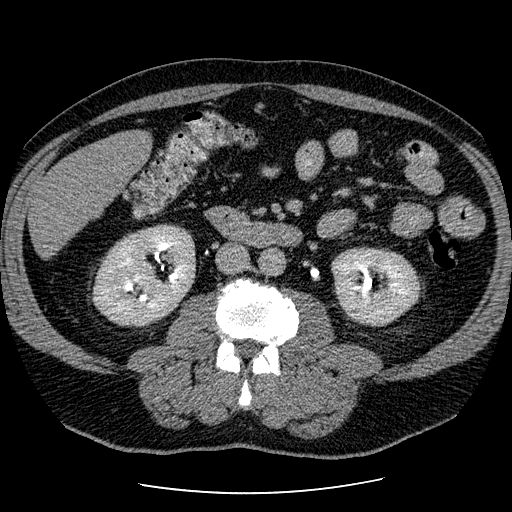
Picture 1: Axial slice of a delayed-phase CT, soft-tissue window.
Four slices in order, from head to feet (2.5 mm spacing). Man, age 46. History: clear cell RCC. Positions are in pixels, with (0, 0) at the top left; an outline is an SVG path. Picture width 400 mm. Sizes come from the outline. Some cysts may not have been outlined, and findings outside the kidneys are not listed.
FINDINGS:
1. Right kidney: 94 × 70 mm; outline M161 224L178 226L188 231L194 243L195 276L189 291L171 313L147 325L129 326L113 323L97 310L92 299L95 277L103 258L116 241L139 229Z.
2. The picture shows the left kidney, 75 mm in long axis; outline M367 247L386 249L402 255L419 277L418 300L396 320L384 325L358 323L349 319L334 290L331 264L337 254L349 249Z.
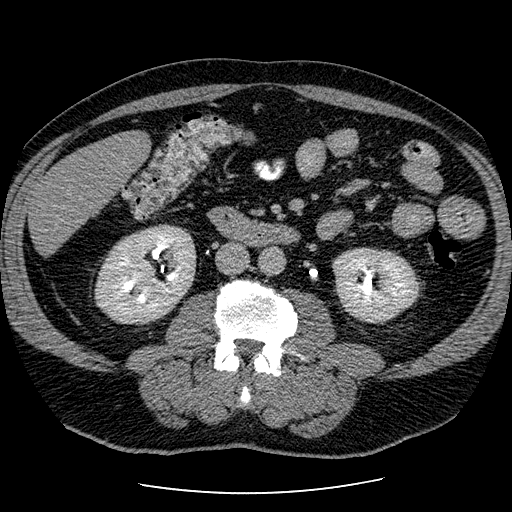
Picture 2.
FINDINGS:
1. The right kidney is seen (92 × 68 mm); outline M160 224L186 229L191 236L196 255L194 279L186 294L169 313L155 321L136 324L117 323L96 305L94 290L98 273L111 248L125 236Z.
2. Left kidney: 73 × 60 mm; outline M363 247L396 252L409 262L420 286L418 299L384 323L357 320L345 311L335 289L332 263L341 252Z.
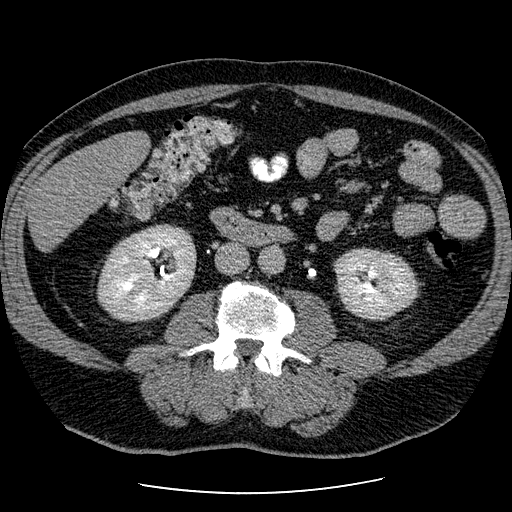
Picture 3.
FINDINGS:
1. Right kidney: 90 × 66 mm; outline M165 224L188 231L195 247L196 262L191 283L180 299L162 315L147 321L127 322L112 318L97 297L99 277L111 248L133 233Z.
2. The picture shows the left kidney, 71 × 56 mm; outline M366 248L391 252L402 257L418 282V297L408 306L384 320H370L350 313L340 299L333 268L334 262L345 252Z.
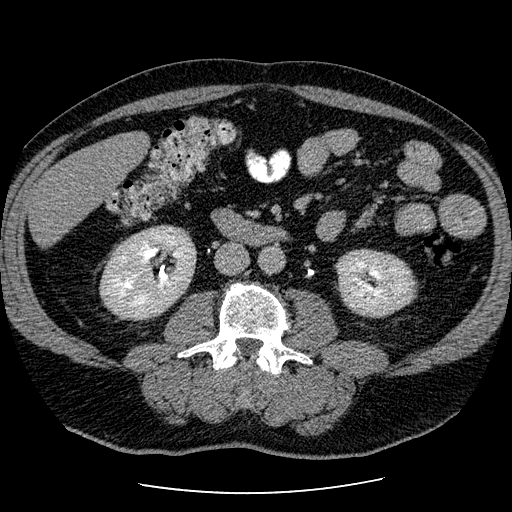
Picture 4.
FINDINGS:
1. The right kidney is seen (87 × 64 mm); outline M167 225L186 230L194 244L196 261L194 273L184 293L165 311L150 319H119L110 313L102 302L99 287L109 254L115 246L146 228Z.
2. The picture shows the left kidney, 68 × 54 mm; outline M367 249L391 253L405 262L411 270L417 286L416 296L408 304L384 317L372 318L351 312L340 296L335 264L342 255L353 250Z.